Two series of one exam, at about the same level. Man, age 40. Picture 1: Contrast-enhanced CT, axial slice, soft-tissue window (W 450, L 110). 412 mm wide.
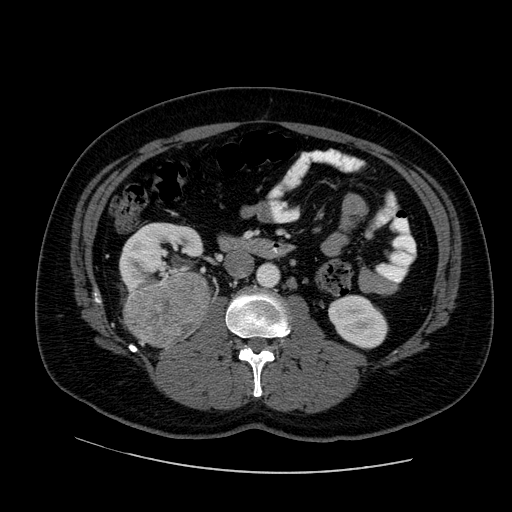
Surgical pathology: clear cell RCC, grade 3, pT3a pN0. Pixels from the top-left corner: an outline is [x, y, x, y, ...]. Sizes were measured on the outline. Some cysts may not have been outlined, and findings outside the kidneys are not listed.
The picture shows the right kidney, 75 × 57 mm; outline [163, 222, 191, 227, 198, 232, 203, 251, 194, 267, 197, 271, 201, 268, 201, 275, 192, 270, 177, 271, 160, 280, 146, 282, 128, 294, 121, 280, 118, 262, 125, 241, 139, 227]. The picture shows the region outlined for the tumor in the right kidney, outline [178, 272, 196, 272, 206, 280, 211, 288, 211, 297, 204, 320, 197, 330, 170, 347, 158, 348, 142, 342, 131, 335, 123, 323, 122, 309, 127, 296, 140, 286]. The picture shows the left kidney, 52 × 37 mm, averaging 185 HU; outline [347, 295, 358, 295, 367, 299, 379, 309, 387, 324, 387, 332, 382, 342, 375, 347, 362, 348, 338, 335, 328, 313, 331, 302].
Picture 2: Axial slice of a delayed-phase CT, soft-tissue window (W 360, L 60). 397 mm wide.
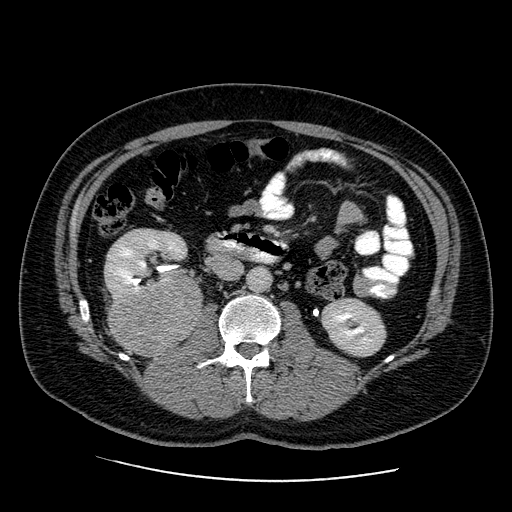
Right kidney: 74 × 53 mm; outline [144, 227, 168, 230, 182, 236, 187, 245, 188, 255, 180, 264, 191, 270, 192, 278, 178, 273, 165, 275, 151, 283, 125, 288, 112, 300, 104, 283, 104, 262, 106, 252, 118, 237, 134, 228]. The region outlined for the tumor in the right kidney is seen; outline [175, 274, 196, 281, 202, 294, 202, 305, 188, 338, 152, 357, 130, 353, 112, 338, 106, 319, 107, 311, 122, 289, 151, 284]. The left kidney is seen (54 × 42 mm, about 130 HU); outline [343, 298, 352, 298, 377, 311, 386, 333, 379, 350, 362, 357, 340, 350, 330, 340, 321, 322, 321, 313, 326, 305].